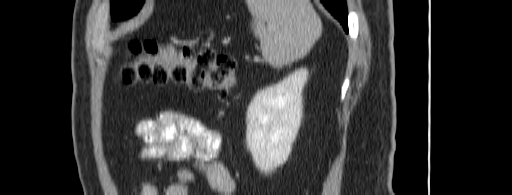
TECHNIQUE: Sagittal reformat of a contrast-enhanced CT, soft-tissue window.
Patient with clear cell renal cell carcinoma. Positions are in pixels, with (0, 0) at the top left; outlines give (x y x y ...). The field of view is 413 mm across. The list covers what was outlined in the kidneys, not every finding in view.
FINDINGS: The left kidney is seen (93 × 46 mm); outline (296 68 307 68 309 75 302 90 302 119 290 154 282 166 265 175 255 166 246 148 246 108 261 87 276 82).